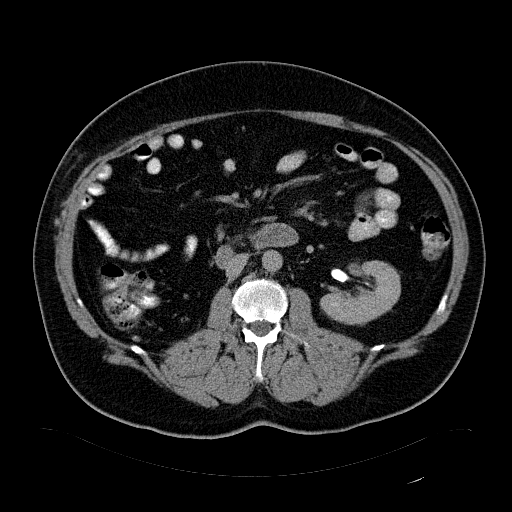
Contrast-enhanced CT (delayed phase), axial slice, soft-tissue window.
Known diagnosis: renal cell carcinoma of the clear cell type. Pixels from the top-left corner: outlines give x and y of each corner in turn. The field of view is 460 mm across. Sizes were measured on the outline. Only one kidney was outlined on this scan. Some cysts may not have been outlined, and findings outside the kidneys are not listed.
- Left kidney (part 1 of 2): <outline>345 273 351 279 351 280 346 280 343 282 337 280</outline>
- Left kidney (part 2 of 2): 7.7 × 5.3 cm; <outline>365 261 383 261 398 273 400 282 398 299 391 310 364 324 345 324 331 319 321 309 321 297 330 292 328 288 329 286 350 291 353 295 356 291 356 286 371 289 364 282 368 280 349 272 348 267 351 265 361 265</outline>